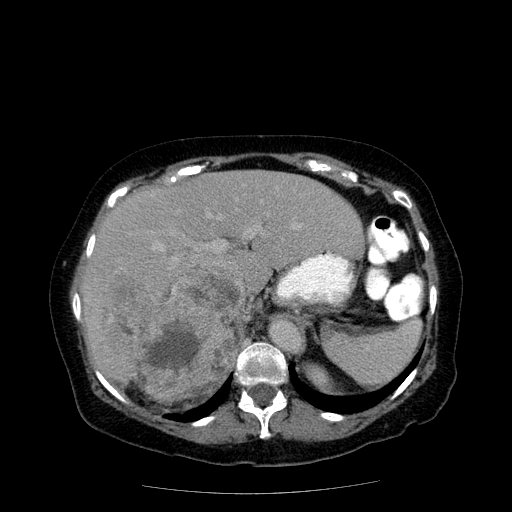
Picture 1: Axial slice of a contrast-enhanced CT (delayed phase), soft-tissue window (W 400, L 90).
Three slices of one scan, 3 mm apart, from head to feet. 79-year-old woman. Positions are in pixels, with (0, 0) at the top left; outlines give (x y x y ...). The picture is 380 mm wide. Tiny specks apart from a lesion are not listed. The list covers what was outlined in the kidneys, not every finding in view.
[{"finding": "tumor in the right kidney", "details": "111 × 92 mm", "outline": "(216 264 227 268 242 277 246 296 241 315 232 324 236 351 227 374 215 390 201 397 174 402 154 398 148 391 142 364 135 356 128 338 120 330 118 321 126 314 125 297 131 291 141 291 152 297 160 296 168 292 179 276 197 267)"}, {"finding": "left kidney", "details": "29 × 14 mm", "outline": "(304 364 315 364 325 369 332 383 331 392 320 390 307 378 304 371)"}]
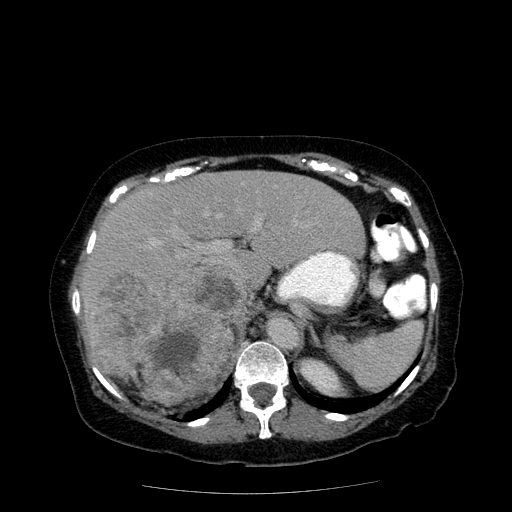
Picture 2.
[{"finding": "tumor in the right kidney", "details": "114 × 99 mm", "outline": "(209 262 227 264 242 274 247 297 242 321 232 326 233 350 215 392 176 403 161 402 149 392 141 366 131 356 125 341 117 337 103 318 110 311 112 299 132 284 141 284 156 292 164 289 182 269)"}, {"finding": "left kidney", "details": "41 × 20 mm", "outline": "(310 358 322 361 331 366 341 381 344 389 344 394 329 395 316 390 300 374 299 360)"}]
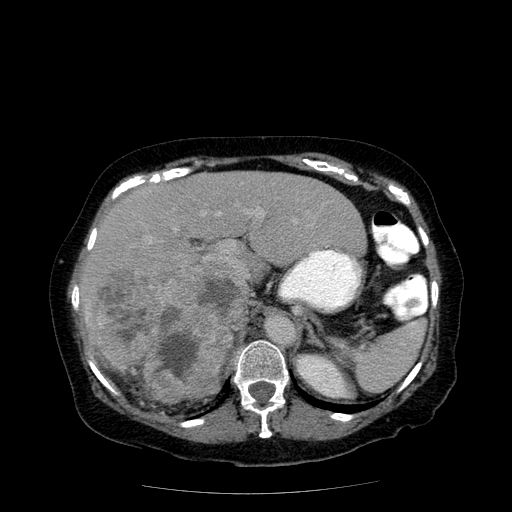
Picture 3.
[{"finding": "tumor in the right kidney", "details": "117 × 98 mm", "outline": "(206 257 225 260 244 276 248 286 244 323 232 329 233 343 221 369 219 388 215 393 195 400 161 400 152 395 140 367 130 362 126 349 102 334 95 315 103 307 106 295 132 279 146 279 156 285 178 268 194 264)"}, {"finding": "left kidney", "details": "52 × 26 mm", "outline": "(300 354 316 354 330 359 351 381 355 392 354 397 333 398 311 389 296 370 296 356)"}]
Pathology of the tumor in the right kidney: clear cell renal cell carcinoma.